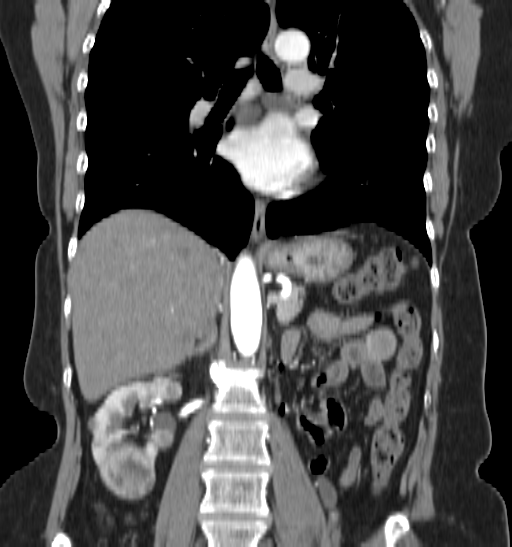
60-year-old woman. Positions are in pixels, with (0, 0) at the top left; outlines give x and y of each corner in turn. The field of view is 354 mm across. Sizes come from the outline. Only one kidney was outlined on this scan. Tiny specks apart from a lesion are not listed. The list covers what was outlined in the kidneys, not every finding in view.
FINDINGS:
1. The picture shows a mass in the right kidney (part 1 of 2), 40 × 36 mm; <outline>123 447 138 448 153 465 152 488 140 498 119 497 108 489 100 476 101 463 111 452</outline>.
2. The picture shows a mass in the right kidney (part 2 of 2), 27 × 14 mm; <outline>164 412 168 413 173 417 175 422 175 427 173 431 173 441 170 445 160 450 154 444 154 439 158 428 156 419 159 413</outline>.
3. The picture shows the right kidney, <outline>152 378 173 378 174 385 179 383 181 388 180 397 176 396 174 402 157 409 158 414 155 419 157 429 153 444 158 450 154 463 140 449 145 445 145 435 150 432 149 419 152 412 150 408 142 411 137 404 123 423 126 429 134 425 139 426 137 432 126 436 128 441 136 445 123 446 112 452 97 466 91 449 93 436 91 431 98 427 94 413 106 395 116 387 129 382 146 382</outline>.
IMPRESSION: Tissue diagnosis of the mass in the right kidney: chromophobe RCC.
Contrast-enhanced CT (arterial phase), coronal reformat, soft-tissue window.